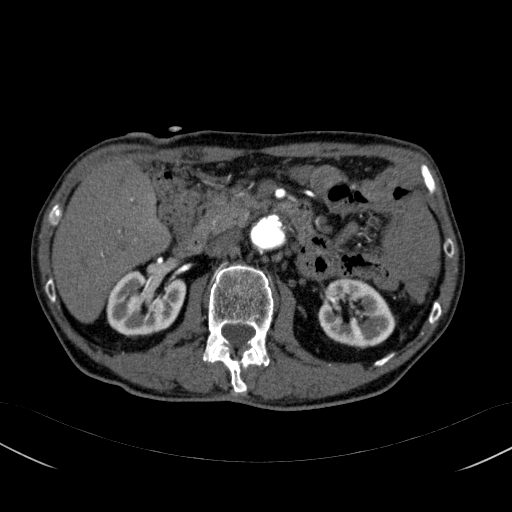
TECHNIQUE: Arterial-phase CT, axial slice, soft-tissue window (W 450, L 110), mean of 3 thin slices.
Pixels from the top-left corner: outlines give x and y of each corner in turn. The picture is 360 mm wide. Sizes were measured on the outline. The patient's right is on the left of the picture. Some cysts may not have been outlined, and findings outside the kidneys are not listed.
FINDINGS:
1. Right kidney: 6.1 cm in long axis; <outline>134 271 145 276 162 276 162 281 156 289 158 293 162 291 167 278 174 277 181 279 185 284 185 296 175 320 164 329 149 334 126 335 115 330 107 319 107 306 110 292 119 278</outline>.
2. Left kidney: 5.7 cm in long axis; <outline>337 279 355 279 367 284 381 294 395 322 393 331 377 345 366 347 347 345 331 338 324 332 318 316 326 286</outline>.